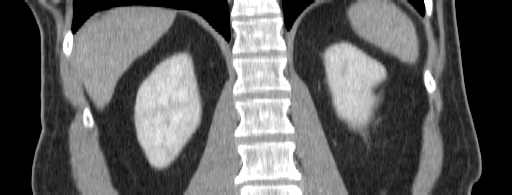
Contrast-enhanced CT, coronal reformat, soft-tissue window (W 400, L 40).
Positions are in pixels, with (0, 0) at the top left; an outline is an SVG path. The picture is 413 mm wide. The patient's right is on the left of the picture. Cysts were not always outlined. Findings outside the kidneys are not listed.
[{"finding": "right kidney", "details": "98 × 55 mm, about 155 HU", "outline": "M173 53H189L201 97V120L178 157L164 169H155L149 163L137 138L134 122L136 96L142 81L159 62Z"}, {"finding": "left kidney", "details": "77 × 51 mm, mean 135 HU", "outline": "M341 40L348 41L376 59L387 72L386 79L375 90L380 100L374 119L361 132L351 129L338 119L325 82V68L321 53L330 44Z"}]